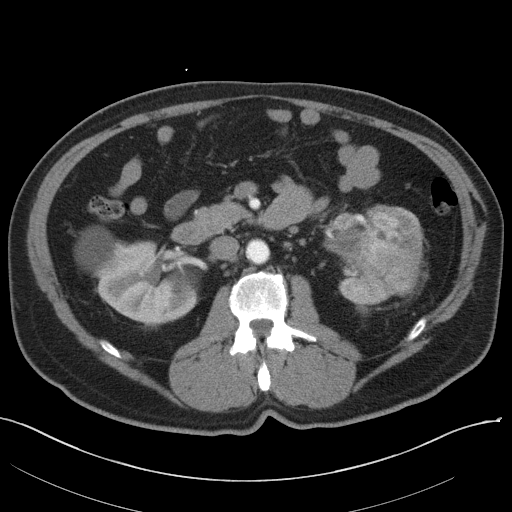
Picture 1: Contrast-enhanced CT, axial slice, soft-tissue window (W 400, L 40).
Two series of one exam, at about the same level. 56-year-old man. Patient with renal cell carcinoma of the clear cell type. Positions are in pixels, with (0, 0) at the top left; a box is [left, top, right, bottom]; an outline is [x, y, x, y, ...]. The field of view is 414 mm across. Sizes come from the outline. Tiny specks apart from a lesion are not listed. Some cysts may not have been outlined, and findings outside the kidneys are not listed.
Cyst in the middle part of the right kidney (no. 1): 40 × 36 mm, about 5 HU; outline [93, 226, 103, 227, 119, 242, 116, 266, 97, 275, 93, 275, 77, 262, 74, 250, 81, 232]. The picture shows the right kidney, 85 mm in long axis, about 80 HU; outline [120, 241, 153, 241, 157, 250, 165, 250, 170, 257, 181, 259, 183, 262, 180, 267, 162, 273, 159, 279, 168, 275, 171, 290, 177, 296, 196, 289, 197, 300, 195, 306, 172, 321, 149, 325, 120, 313, 102, 300, 97, 291, 96, 276, 116, 267]. The picture shows the outer part of the cyst in the middle part of the right kidney (no. 2), 27 × 25 mm; outline [182, 264, 189, 264, 191, 265, 190, 269, 197, 270, 196, 274, 198, 276, 198, 280, 196, 285, 196, 288, 195, 289, 188, 291, 184, 295, 177, 295, 173, 293, 172, 290, 172, 285, 168, 279, 168, 276, 174, 267, 180, 267]. The left kidney (part 1 of 2) is seen (mean 80 HU); outline [344, 262, 356, 267, 369, 284, 380, 288, 385, 295, 390, 296, 373, 304, 356, 304, 344, 298, 340, 292, 339, 287, 340, 280, 345, 277, 343, 273]. Left kidney (part 2 of 2): box [415, 218, 420, 228]. A mass in the left kidney is seen (87 × 66 mm, averaging 60 HU); outline [383, 205, 403, 208, 413, 214, 422, 236, 422, 261, 418, 282, 412, 292, 403, 296, 386, 295, 380, 288, 369, 284, 356, 267, 343, 261, 333, 247, 329, 227, 340, 213, 362, 217, 368, 209].
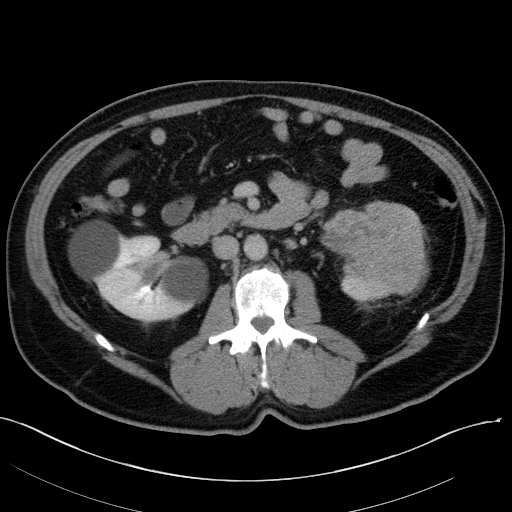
Picture 2: Axial slice of a delayed-phase CT, soft-tissue window (W 350, L 50).
The picture shows a cyst in the middle part of the right kidney (no. 1), 50 × 42 mm, mean 0 HU; outline [96, 220, 102, 221, 120, 234, 120, 252, 111, 269, 92, 280, 86, 280, 71, 264, 71, 238, 80, 226]. The picture shows the right kidney, outline [121, 235, 149, 235, 159, 238, 160, 249, 170, 251, 174, 258, 161, 275, 160, 288, 173, 300, 194, 304, 190, 310, 174, 319, 143, 323, 117, 311, 100, 297, 93, 280, 107, 273, 117, 261]. The picture shows a cyst in the middle part of the right kidney (no. 2), 41 × 40 mm, averaging 10 HU; outline [179, 256, 198, 259, 206, 268, 207, 291, 204, 298, 198, 302, 184, 303, 173, 300, 160, 288, 160, 278, 163, 271]. Left kidney: about 90 HU; outline [343, 271, 368, 292, 385, 297, 371, 301, 358, 301, 352, 299, 340, 287]. Mass in the left kidney: 93 mm in long axis, averaging 60 HU; outline [375, 201, 402, 204, 415, 212, 423, 227, 428, 273, 422, 286, 405, 295, 392, 293, 383, 296, 368, 292, 343, 271, 343, 258, 332, 249, 325, 238, 324, 227, 327, 220, 342, 210, 362, 211, 366, 205].
Mean attenuation of the mass in the left kidney: 60 HU on picture 1 and 60 HU on picture 2 (delayed phase).